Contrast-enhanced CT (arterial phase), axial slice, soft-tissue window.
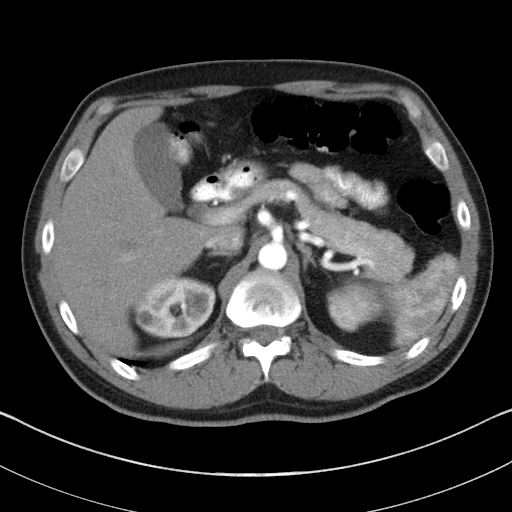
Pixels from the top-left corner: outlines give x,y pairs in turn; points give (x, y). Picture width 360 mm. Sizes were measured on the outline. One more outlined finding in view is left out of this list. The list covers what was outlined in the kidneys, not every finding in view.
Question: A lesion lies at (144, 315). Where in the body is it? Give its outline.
Answer: Right renal cyst (no. 1), 13 mm in long axis; outline (147,310,153,316,153,321,149,324,142,324,136,318,136,315,141,311).
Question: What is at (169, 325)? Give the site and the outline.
Answer: Right kidney, 60 × 44 mm; outline (189,277,212,286,215,297,211,313,190,335,164,338,150,335,134,320,136,302,146,290,162,279).
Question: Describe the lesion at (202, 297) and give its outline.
Answer: Right renal cyst (no. 2), 13 × 11 mm; outline (196,294,202,294,206,296,207,301,204,310,194,306,193,304,194,296).
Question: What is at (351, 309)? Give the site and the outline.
Answer: Left kidney, 39 × 32 mm; outline (336,288,359,288,368,299,379,304,378,314,354,331,343,330,328,313,327,293).